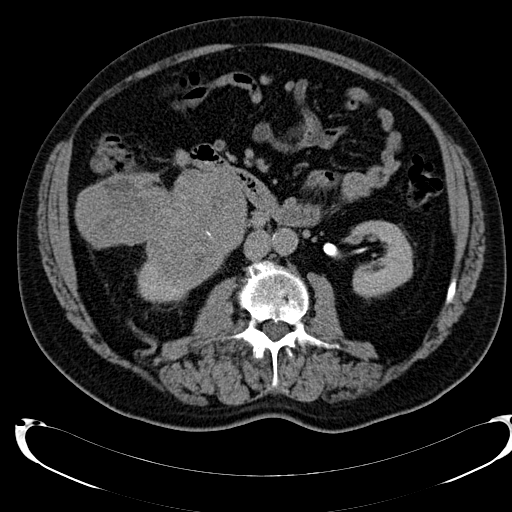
TECHNIQUE: Axial slice of a contrast-enhanced CT (delayed phase), soft-tissue window (W 360, L 60).
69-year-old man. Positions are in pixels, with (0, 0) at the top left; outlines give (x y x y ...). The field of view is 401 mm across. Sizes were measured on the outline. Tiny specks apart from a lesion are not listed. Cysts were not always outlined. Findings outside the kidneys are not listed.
FINDINGS:
1. Tumor in the right kidney: 135 × 93 mm; outline (185 170 216 172 237 181 246 202 246 228 241 241 212 276 190 288 161 282 147 260 145 243 93 247 81 235 75 215 78 196 83 190 116 173 141 171 152 173 155 184 168 191).
2. The picture shows the right kidney, outline (146 260 161 282 190 289 187 297 177 303 153 303 145 300 138 293 137 272).
3. The left kidney (part 1 of 2) is seen (14 × 5 mm); outline (367 247 367 250 361 253 351 254 352 250).
4. The picture shows the left kidney (part 2 of 2), 63 mm in long axis; outline (371 220 383 220 396 224 403 231 413 252 413 270 408 281 377 297 365 298 353 290 353 271 359 264 382 256 385 249 379 239 372 241 365 237 353 244 346 242 346 238 351 228 358 224).
IMPRESSION: Tissue diagnosis of the tumor in the right kidney: clear cell RCC.